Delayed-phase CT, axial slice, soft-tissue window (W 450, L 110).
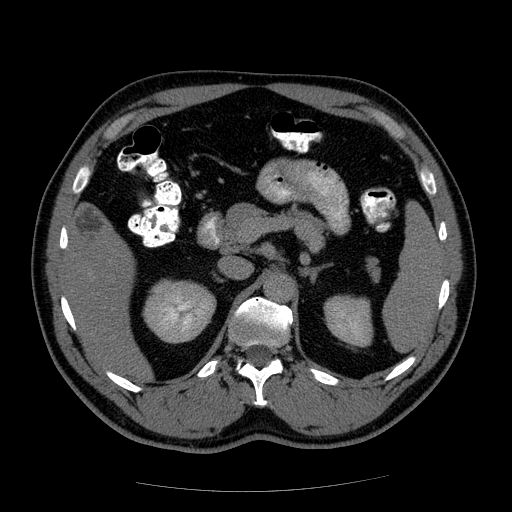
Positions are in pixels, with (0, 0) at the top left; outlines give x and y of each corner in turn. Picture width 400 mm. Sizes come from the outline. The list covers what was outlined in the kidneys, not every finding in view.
| Finding | Details | Position |
|---|---|---|
| Right kidney | 60 mm in long axis, mean 135 HU | <outline>162 278 190 280 202 284 216 300 210 323 192 340 167 343 160 340 144 321 142 311 149 291</outline> |
| Left kidney | 50 × 39 mm, mean 125 HU | <outline>339 294 365 297 370 300 372 341 370 346 353 347 331 334 324 319 325 300</outline> |